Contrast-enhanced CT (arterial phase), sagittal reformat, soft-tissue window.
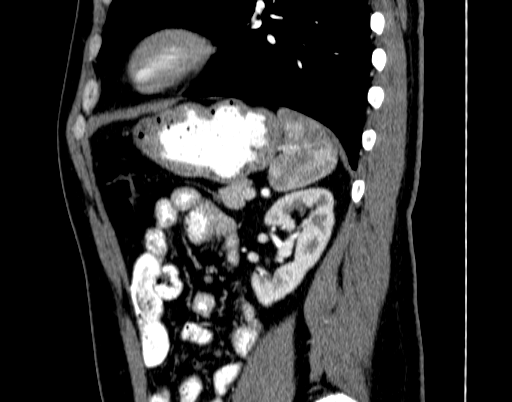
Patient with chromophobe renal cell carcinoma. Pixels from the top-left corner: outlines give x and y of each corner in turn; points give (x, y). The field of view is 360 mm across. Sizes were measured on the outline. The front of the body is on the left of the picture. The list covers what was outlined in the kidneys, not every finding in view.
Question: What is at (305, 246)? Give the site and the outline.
Answer: Left kidney; <outline>322 188 329 190 333 198 334 221 329 239 319 258 306 271 300 283 290 292 270 304 262 304 252 285 252 276 255 274 271 275 277 267 292 260 295 245 293 234 310 212 308 207 302 212 294 210 290 214 293 227 289 231 270 228 264 222 264 216 276 200 295 190</outline>.